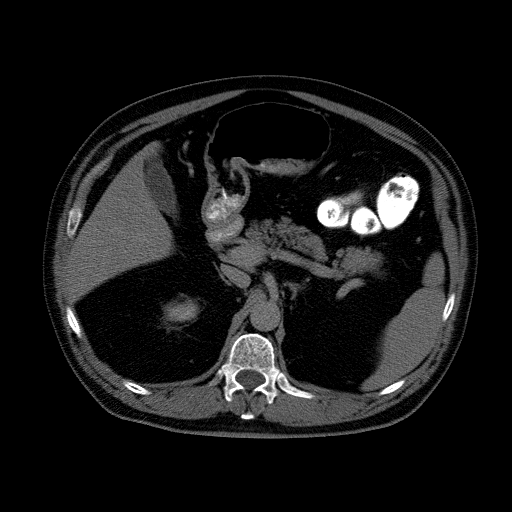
Delayed-phase CT, axial slice, soft-tissue window (W 450, L 110).
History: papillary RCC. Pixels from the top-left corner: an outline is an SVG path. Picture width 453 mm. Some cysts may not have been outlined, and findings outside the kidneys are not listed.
- Right kidney: 3.3 × 2.0 cm, averaging 55 HU; outline M188 298L194 300L197 303L199 311L196 317L193 319L183 321H171L164 319L163 308L168 303L175 301L181 303Z